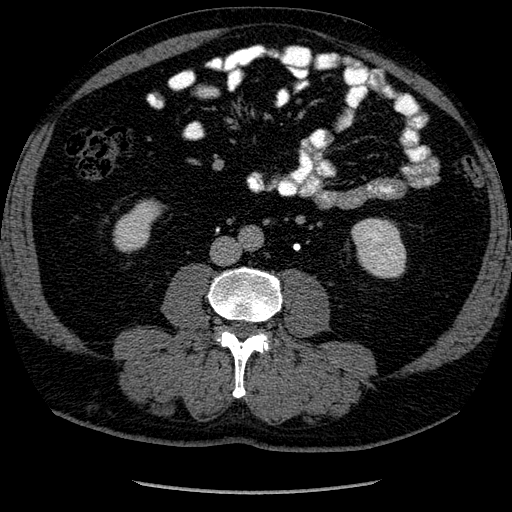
Picture 1: Delayed-phase CT, axial slice, soft-tissue window (W 450, L 110).
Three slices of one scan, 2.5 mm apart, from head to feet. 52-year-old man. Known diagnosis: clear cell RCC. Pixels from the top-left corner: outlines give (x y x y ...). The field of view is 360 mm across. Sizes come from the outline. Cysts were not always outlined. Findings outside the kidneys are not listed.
The right kidney is seen (46 × 27 mm, mean 140 HU); outline (141 199 158 200 164 208 152 225 147 244 128 254 115 250 112 231 120 216). The left kidney is seen (49 × 37 mm, averaging 170 HU); outline (376 218 396 225 406 257 405 270 400 277 376 277 359 266 351 229 357 222).
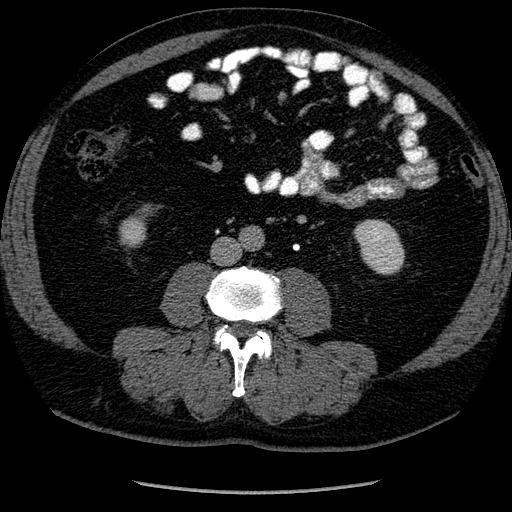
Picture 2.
Right kidney: outline (144 204 158 206 156 212 148 218 146 237 140 246 126 247 118 243 118 227 120 222). The left kidney is seen (45 mm in long axis, about 165 HU); outline (367 220 380 220 395 228 404 253 403 265 399 272 386 275 376 273 367 267 360 256 359 244 353 234 357 224).
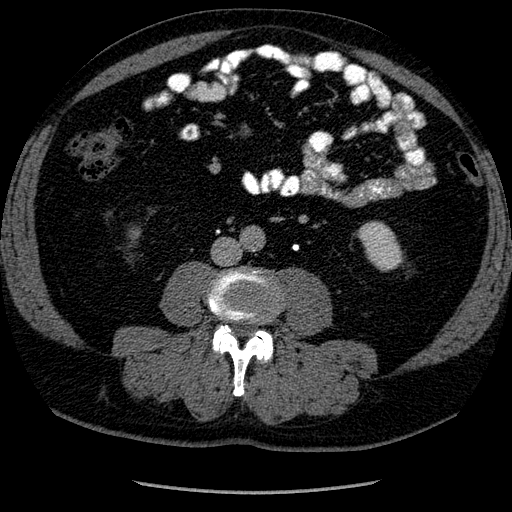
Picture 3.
Right kidney: 14 × 10 mm, mean 45 HU; outline (134 225 139 226 141 230 140 236 135 243 130 243 127 236 128 228). Left kidney: 40 × 27 mm, mean 155 HU; outline (370 221 378 221 394 231 403 259 398 268 384 272 372 266 356 235 359 226).